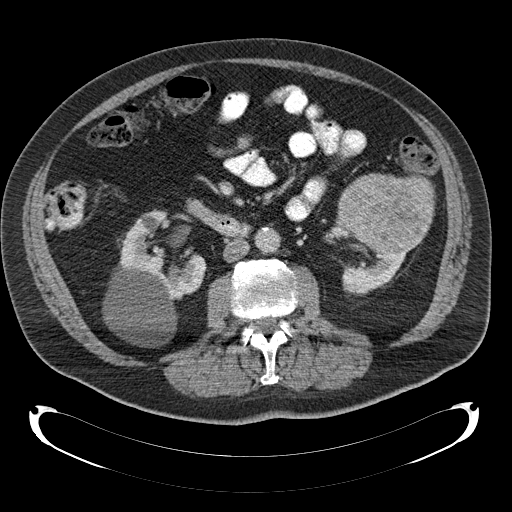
Picture 1: Venous-phase CT, axial slice, soft-tissue window (W 400, L 40).
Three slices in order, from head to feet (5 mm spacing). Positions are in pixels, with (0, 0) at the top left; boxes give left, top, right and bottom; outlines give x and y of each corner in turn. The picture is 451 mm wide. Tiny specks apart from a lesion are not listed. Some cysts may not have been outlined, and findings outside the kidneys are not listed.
FINDINGS:
1. The picture shows a cyst in the right kidney, 81 mm in long axis, averaging 20 HU; <outline>118 265 140 268 163 278 177 315 175 329 169 341 158 346 139 346 117 335 103 320 102 302 113 269</outline>.
2. The picture shows the right kidney (part 1 of 2), <outline>152 210 164 211 168 222 167 226 158 226 152 237 145 239 151 242 147 248 147 253 152 254 155 245 163 248 164 273 168 273 172 264 180 268 190 255 184 255 186 250 201 256 205 262 203 279 198 288 180 299 172 299 168 286 158 274 119 264 122 242 136 219 140 217 141 224 148 229 155 229 157 220 144 214</outline>.
3. Right kidney (part 2 of 2): 12 × 11 mm; <box>169 234 181 246</box>.
4. The left kidney (part 1 of 3) is seen (9 mm in long axis); <box>339 231 347 237</box>.
5. The left kidney (part 2 of 3) is seen; <outline>348 244 363 244 366 246 368 256 360 250 352 249</outline>.
6. The picture shows the left kidney (part 3 of 3), mean 110 HU; <outline>408 251 392 278 381 287 363 295 348 293 343 289 344 265 348 264 358 267 360 261 363 261 368 267 374 263 376 253 396 255</outline>.
7. A mass in the left kidney is seen (93 mm in long axis, mean 80 HU); <outline>372 173 396 177 421 175 433 186 435 196 432 221 425 237 415 247 397 254 375 252 358 239 348 237 336 225 338 202 344 189 359 176</outline>.
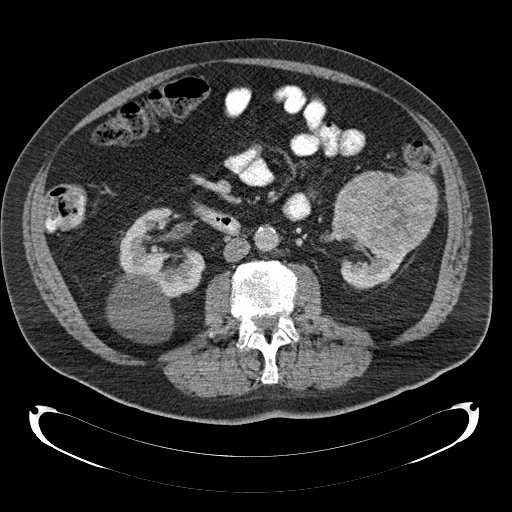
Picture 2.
FINDINGS:
1. Cyst in the right kidney: 70 × 57 mm, about 20 HU; <outline>147 273 160 283 169 297 174 327 168 339 151 343 136 341 112 327 107 318 107 298 120 275</outline>.
2. The right kidney is seen; <outline>167 208 171 213 163 228 156 227 148 232 152 238 169 233 174 228 180 233 180 237 168 240 149 241 144 243 147 252 152 245 155 245 164 252 182 254 183 249 194 250 203 258 204 267 197 286 178 296 170 298 151 275 124 272 119 263 120 243 135 219 152 209</outline>.
3. The left kidney is seen (averaging 105 HU); <outline>354 243 364 247 372 256 371 252 389 257 405 255 386 282 367 289 354 288 342 277 341 267 344 258 354 263 370 263 369 257 361 250 353 248</outline>.
4. Mass in the left kidney: 100 × 82 mm, mean 80 HU; <outline>368 170 403 175 408 170 413 170 432 177 438 192 438 208 432 226 421 243 403 255 389 256 377 254 352 239 336 237 332 226 336 195 354 175</outline>.
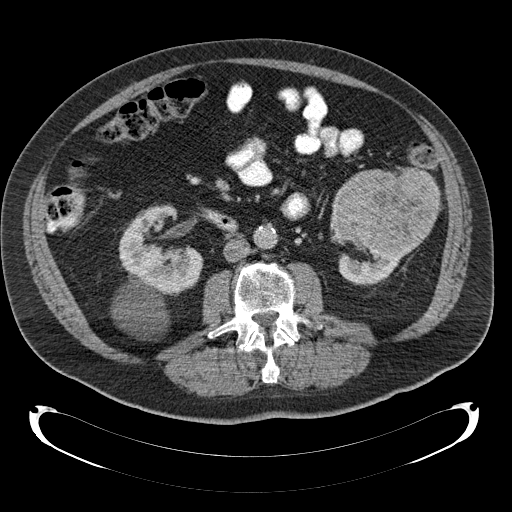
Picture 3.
FINDINGS:
1. Cyst in the right kidney: 61 × 48 mm, averaging 15 HU; <outline>131 274 162 293 168 311 169 323 166 330 159 336 156 333 152 335 151 340 138 339 119 328 110 312 112 298</outline>.
2. The right kidney (part 1 of 2) is seen (about 100 HU); <outline>157 205 173 206 176 217 174 220 170 215 165 218 158 231 151 227 144 243 156 244 165 250 171 246 189 246 197 250 203 260 197 282 173 295 163 294 136 275 129 274 119 258 119 242 129 223 141 210</outline>.
3. The right kidney (part 2 of 2) is seen; <outline>176 226 178 227 180 235 176 237 159 238 170 228</outline>.
4. The left kidney (part 1 of 2) is seen; <outline>332 235 346 241 345 244 343 245 332 242 331 239</outline>.
5. The left kidney (part 2 of 2) is seen (mean 105 HU); <outline>355 244 368 252 400 259 388 277 371 284 357 284 347 280 339 272 338 267 341 253 358 261 372 260 371 254 355 249</outline>.
6. The picture shows a mass in the left kidney, 102 mm in long axis, averaging 80 HU; <outline>410 167 426 170 436 182 440 192 441 209 430 233 422 243 401 257 393 258 380 255 337 238 330 227 332 204 336 192 347 179 360 171 378 169 398 174</outline>.
IMPRESSION: The mass in the left kidney proved to be clear cell RCC.